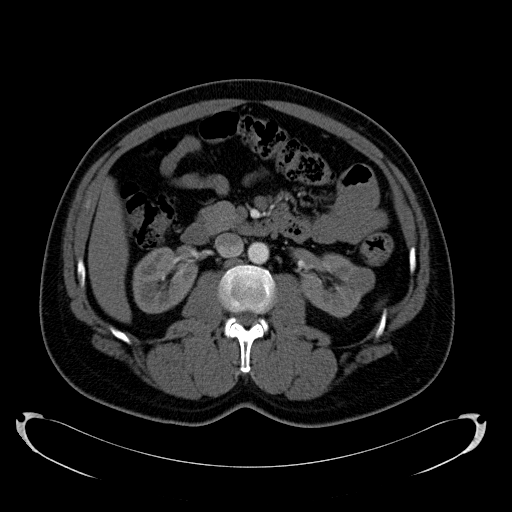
Picture 1: Axial slice of an arterial-phase CT, soft-tissue window (W 450, L 110).
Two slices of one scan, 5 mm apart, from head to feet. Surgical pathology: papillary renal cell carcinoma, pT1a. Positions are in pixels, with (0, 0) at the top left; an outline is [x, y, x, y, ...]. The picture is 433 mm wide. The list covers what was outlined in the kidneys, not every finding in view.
The right kidney is seen (6.2 cm in long axis, about 65 HU); outline [167, 247, 193, 259, 197, 266, 196, 277, 181, 301, 158, 313, 148, 313, 138, 308, 134, 298, 132, 279, 134, 268, 144, 255, 154, 248]. Left kidney: 5.7 × 5.0 cm, about 60 HU; outline [327, 253, 341, 255, 357, 266, 350, 271, 347, 283, 350, 289, 363, 294, 356, 309, 344, 317, 336, 317, 317, 308, 302, 291, 302, 272]. The picture shows a left renal mass, 2.4 × 2.2 cm, about 45 HU; outline [357, 267, 369, 269, 372, 271, 374, 277, 372, 289, 363, 293, 358, 293, 350, 289, 348, 282, 350, 271].
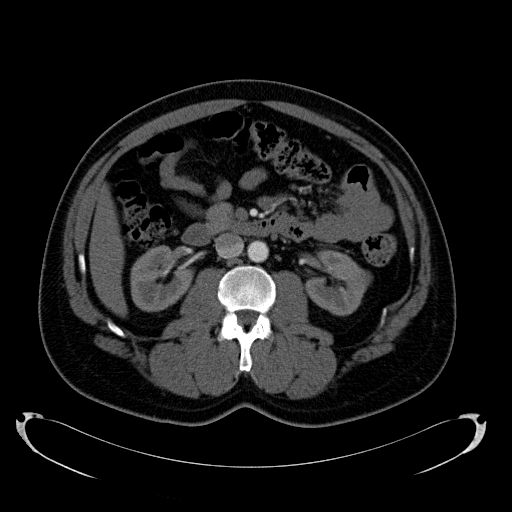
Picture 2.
The right kidney is seen (6.0 cm in long axis, about 60 HU); outline [163, 245, 177, 249, 183, 256, 179, 262, 186, 259, 194, 271, 190, 286, 165, 309, 147, 311, 139, 309, 132, 299, 130, 273, 133, 263, 152, 247]. Left kidney: 6.0 × 5.2 cm, mean 60 HU; outline [320, 250, 333, 250, 348, 255, 362, 269, 355, 271, 349, 281, 356, 288, 365, 289, 356, 309, 347, 315, 335, 315, 319, 307, 305, 290, 305, 282, 311, 271, 318, 276, 325, 277, 327, 286, 337, 283, 336, 280, 329, 278, 330, 275, 310, 265]. The picture shows a left renal mass, 2.0 cm in long axis, averaging 55 HU; outline [356, 271, 369, 271, 372, 275, 372, 281, 364, 289, 356, 288, 350, 282, 350, 277].